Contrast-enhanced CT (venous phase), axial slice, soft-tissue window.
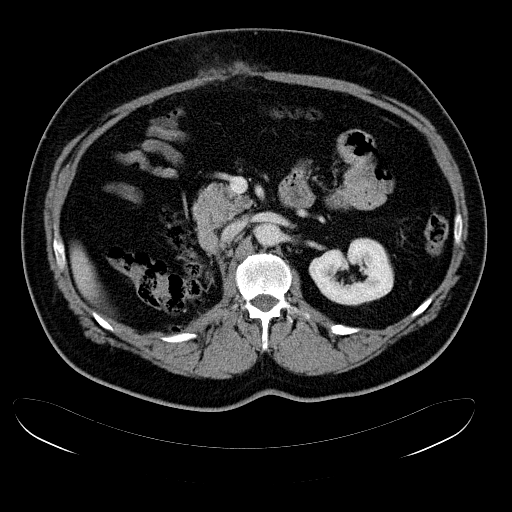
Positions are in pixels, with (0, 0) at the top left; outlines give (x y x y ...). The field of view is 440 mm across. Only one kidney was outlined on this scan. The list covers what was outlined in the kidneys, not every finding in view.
FINDINGS: The picture shows the left kidney, 75 mm in long axis; outline (356 238 373 239 386 251 392 267 393 284 390 291 380 298 357 305 345 305 326 298 309 273 312 259 334 249 346 254 349 243).